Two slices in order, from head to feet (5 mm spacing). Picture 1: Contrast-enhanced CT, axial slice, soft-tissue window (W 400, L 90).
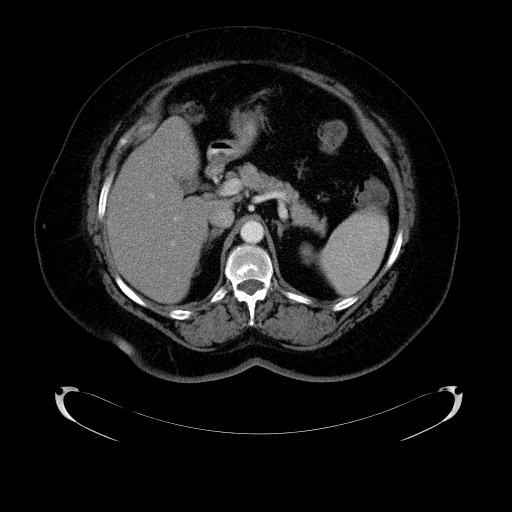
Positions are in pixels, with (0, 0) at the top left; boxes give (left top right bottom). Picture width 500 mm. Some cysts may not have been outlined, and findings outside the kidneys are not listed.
- Left kidney: 20 × 13 mm, about 30 HU; box (300 244 313 263)
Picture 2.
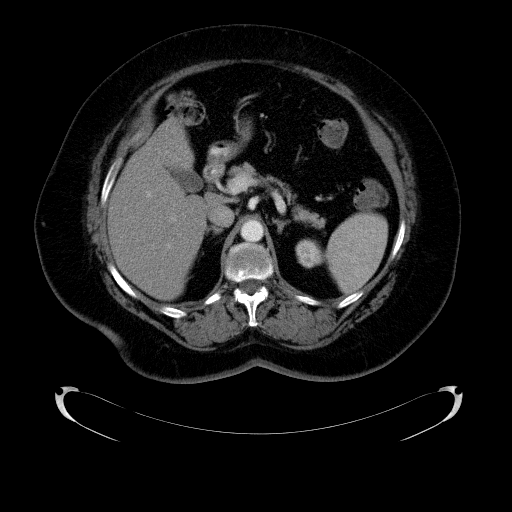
- Left kidney: 32 mm in long axis, about 125 HU; box (295 238 322 267)